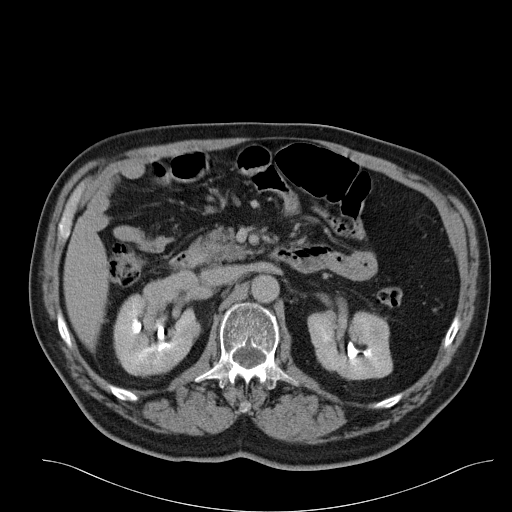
Picture 1: Axial slice of a delayed-phase CT, soft-tissue window.
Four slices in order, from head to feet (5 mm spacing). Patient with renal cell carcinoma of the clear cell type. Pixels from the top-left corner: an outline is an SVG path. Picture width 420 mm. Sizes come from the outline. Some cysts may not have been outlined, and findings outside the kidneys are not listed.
The picture shows the right kidney, 8.0 cm in long axis; outline M159 282L167 292L174 293L186 302L182 311L188 306L192 307L196 320L179 326L177 334L183 340H194L186 357L169 371L144 377L135 376L124 370L116 356L113 327L124 300L132 294L142 293L147 284Z. The picture shows the left kidney, 8.2 × 5.9 cm; outline M338 304H344L349 319L360 311L383 318L389 328L392 368L389 374L381 378L348 379L322 367L316 358L307 325L308 315L329 308L336 312Z.
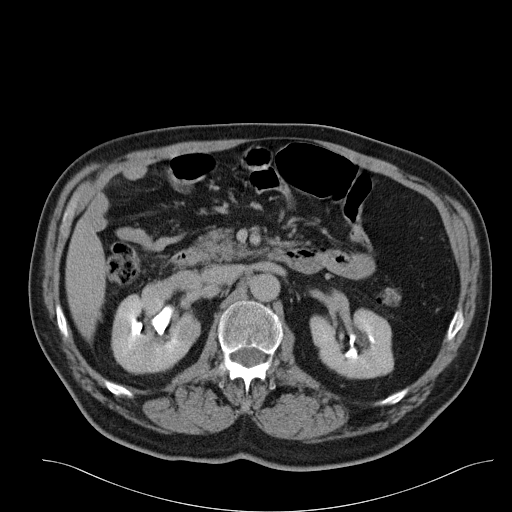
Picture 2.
The picture shows the right kidney, 7.8 cm in long axis; outline M150 283H159L161 288L173 293L168 303L176 304L182 299L189 305L195 317H184L176 322L175 338L181 344H192L172 367L164 371L135 374L125 370L113 356L111 341L114 315L127 295L140 293Z. Left kidney: 8.0 cm in long axis; outline M343 304H348L351 317L360 308L382 316L390 327L393 369L385 375L373 378H348L327 367L319 357L318 348L313 342L309 324L310 317L314 315L326 316L329 308Z.
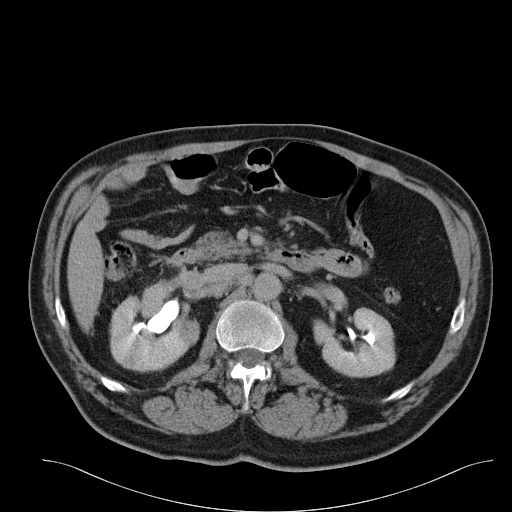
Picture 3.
The right kidney is seen (7.7 cm in long axis); outline M158 283L172 290V296H176L188 304L187 318L177 321L175 327L178 340L188 347L184 355L160 370L142 372L123 367L112 357L109 327L112 311L128 295L140 297L145 287Z. The picture shows the left kidney, 7.5 cm in long axis; outline M360 307H365L389 322L394 336L395 360L389 370L377 375L350 377L326 363L321 347L315 341L313 325L316 319L328 323L329 313L334 311L336 334L347 335L345 326L347 325L359 335L360 331L353 323H348L347 316L353 314Z.
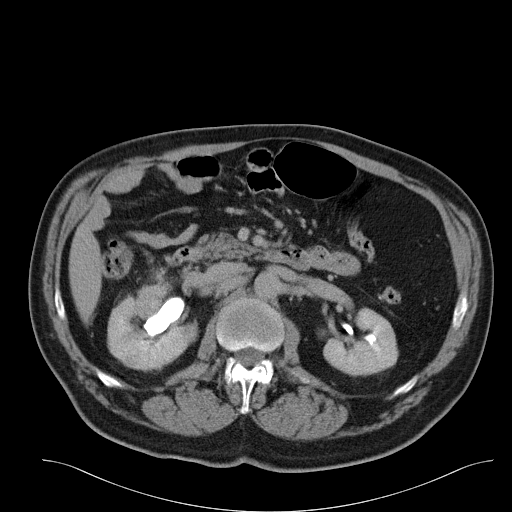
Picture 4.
The picture shows the right kidney, 7.5 × 6.6 cm; outline M157 283L184 300L187 313L178 330L188 345L179 357L159 369L144 371L127 367L112 356L107 346V326L112 308L127 294L135 296L144 285Z. The edge of the tumor in the right kidney is seen (1.4 × 1.2 cm); outline M158 269L163 270L164 277L163 284L155 282L151 279L153 270Z. The picture shows the left kidney, 6.9 × 5.7 cm; outline M352 306L356 312L367 307L389 322L398 350L396 362L392 367L364 376L349 375L333 367L326 361L323 348L326 338L329 336L321 337L318 331L326 328L332 317L336 329L340 334H347L341 322L350 323L358 339L367 332H362L353 321L347 319V308Z.